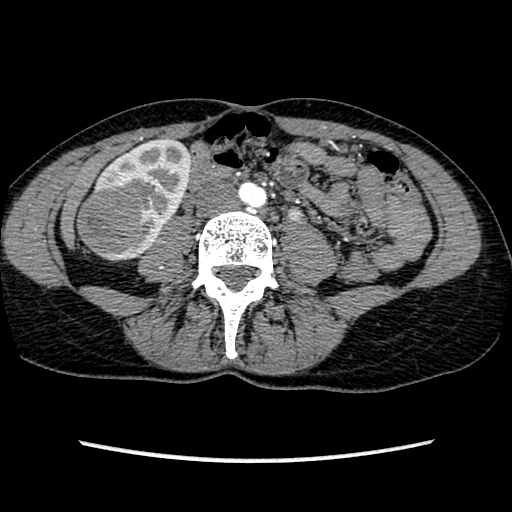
Contrast-enhanced CT (arterial phase), axial slice, soft-tissue window (W 350, L 50).
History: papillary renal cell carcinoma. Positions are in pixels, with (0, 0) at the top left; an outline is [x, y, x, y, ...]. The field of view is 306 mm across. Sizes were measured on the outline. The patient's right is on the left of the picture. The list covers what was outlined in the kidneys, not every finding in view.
- Tumor in the lower pole of the right kidney: 4.5 × 4.2 cm, mean 60 HU; outline [118, 186, 134, 189, 143, 202, 142, 240, 121, 254, 97, 254, 80, 240, 76, 227, 81, 204, 91, 193, 102, 188]
- Right kidney: outline [170, 139, 182, 143, 190, 154, 190, 171, 186, 191, 176, 212, 142, 255, 120, 261, 104, 259, 100, 256, 121, 255, 142, 241, 145, 209, 141, 196, 132, 187, 117, 185, 93, 192, 100, 173, 114, 159, 149, 140]